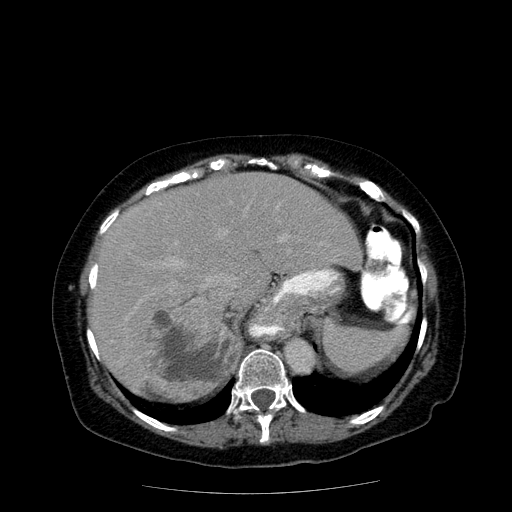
Picture 1: Axial slice of a contrast-enhanced CT (delayed phase), soft-tissue window (W 400, L 90).
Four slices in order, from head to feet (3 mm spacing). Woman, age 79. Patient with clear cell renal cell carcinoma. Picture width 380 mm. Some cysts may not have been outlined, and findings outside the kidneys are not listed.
FINDINGS: Tumor in the right kidney: 77 mm in long axis, averaging 75 HU.
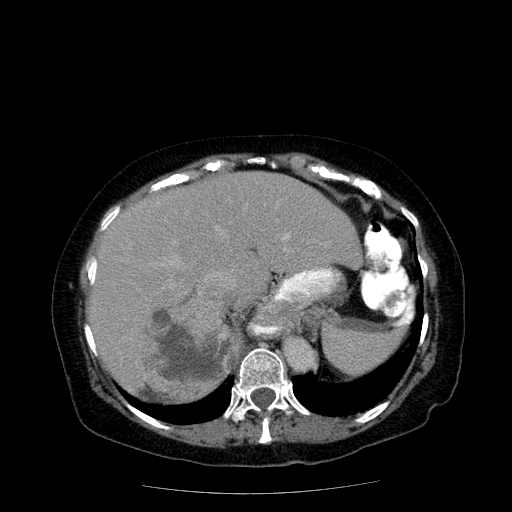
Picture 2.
FINDINGS: Tumor in the right kidney: 86 × 74 mm, averaging 75 HU.
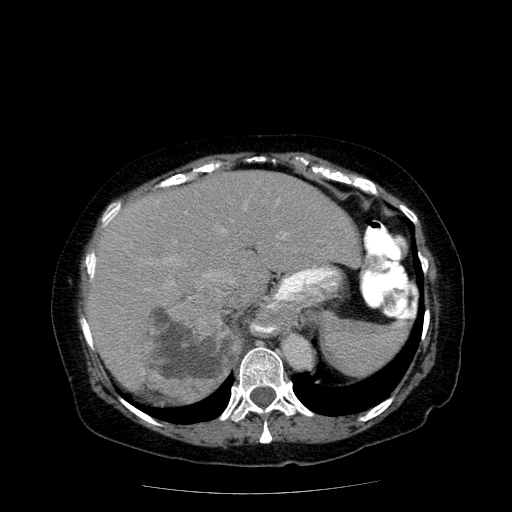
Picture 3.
FINDINGS: A tumor in the right kidney is seen (91 × 74 mm, averaging 75 HU).
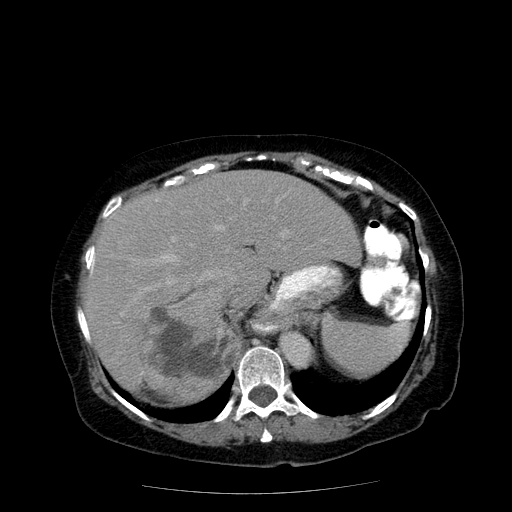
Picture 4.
FINDINGS: A tumor in the right kidney is seen (97 mm in long axis, mean 75 HU).